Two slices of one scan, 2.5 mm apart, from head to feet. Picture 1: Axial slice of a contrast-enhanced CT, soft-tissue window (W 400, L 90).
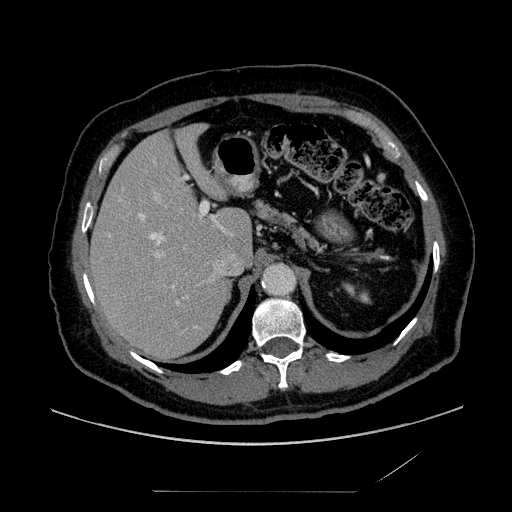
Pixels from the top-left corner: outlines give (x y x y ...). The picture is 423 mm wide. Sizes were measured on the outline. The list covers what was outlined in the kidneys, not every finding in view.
Left kidney: mean 60 HU; outline (345 281 356 286 357 291 364 290 368 291 371 301 370 303 362 302 350 296 342 287 342 282).
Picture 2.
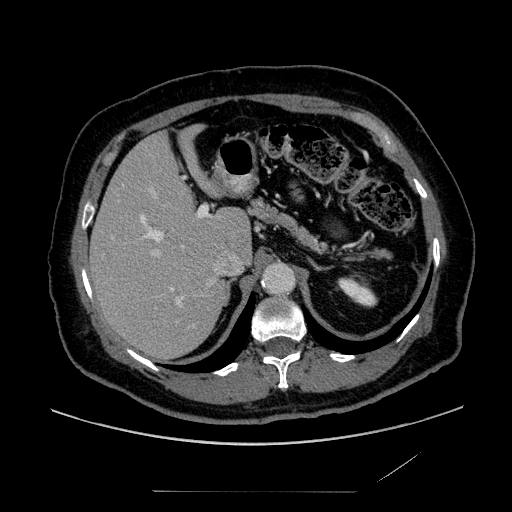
The left kidney is seen (mean 155 HU); outline (342 277 351 277 356 281 366 283 378 298 377 304 374 306 369 307 350 300 349 296 340 289 338 283 338 279).